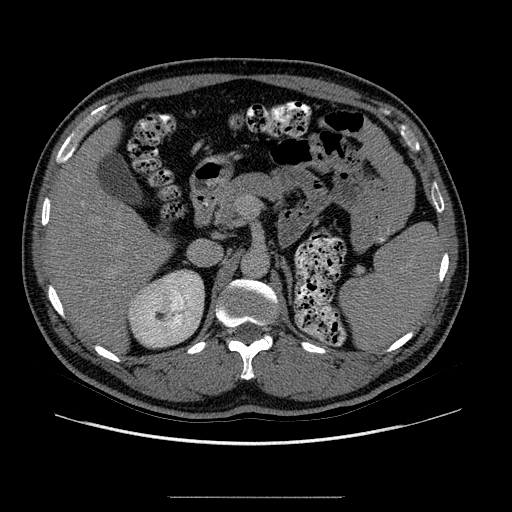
Picture 1: Axial slice of a contrast-enhanced CT (delayed phase), soft-tissue window, mean of 5 thin slices.
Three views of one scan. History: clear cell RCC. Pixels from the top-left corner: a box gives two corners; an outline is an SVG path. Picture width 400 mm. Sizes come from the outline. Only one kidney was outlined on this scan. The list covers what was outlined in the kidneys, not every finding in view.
Right renal mass: 0.9 × 0.8 cm; box x1=155 y1=311 x2=165 y2=320. The picture shows the right kidney, 7.0 × 5.4 cm; outline M185 270L197 274L204 286V306L200 322L194 332L181 343L170 346L149 347L141 344L133 333L129 316V308L134 297L149 284L173 272Z.
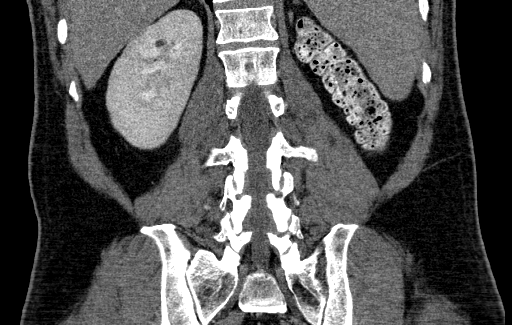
Picture 2: Delayed-phase CT, coronal reformat, soft-tissue window (W 450, L 110).
The picture shows the right kidney, 11.6 × 6.4 cm; outline M171 11H192L201 22L203 36L196 77L180 117L165 141L153 149H140L126 141L110 121L106 96L111 70L129 42L147 26Z. Right renal mass: 0.9 cm in long axis; box x1=155 y1=39 x2=165 y2=46.
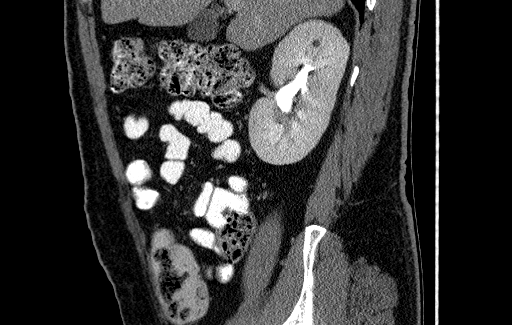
Picture 3: Contrast-enhanced CT (delayed phase), sagittal reformat, soft-tissue window (W 450, L 110).
The picture shows the right kidney, 12.0 × 5.9 cm; outline M302 22H329L340 30L347 42L348 54L327 125L316 144L298 161L286 164L264 161L252 147L249 119L255 102L276 89L271 71L276 46Z. Right renal mass: 0.8 × 0.6 cm; box x1=312 y1=39 x2=320 y2=46.
Whole right renal mass: 0.9 × 0.8 cm across and 0.6 cm from top to bottom; volume about 0.2 mL.